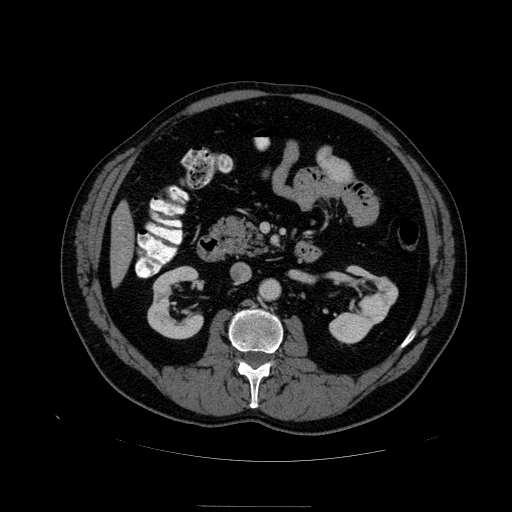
TECHNIQUE: Axial slice of a contrast-enhanced CT, soft-tissue window.
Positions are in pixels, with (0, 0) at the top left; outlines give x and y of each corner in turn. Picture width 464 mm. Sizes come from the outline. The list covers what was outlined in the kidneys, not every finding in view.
FINDINGS:
1. The right kidney is seen; <outline>176 267 192 267 198 274 193 282 183 280 173 286 169 298 175 302 176 308 179 310 197 303 190 310 201 312 203 323 197 333 189 338 166 337 152 328 147 321 147 310 153 298 153 283 162 273</outline>.
2. The left kidney is seen; <outline>355 265 376 276 386 276 396 286 398 294 385 319 373 325 361 340 348 344 334 338 329 332 329 323 333 319 334 313 338 314 347 310 350 300 355 299 357 306 360 299 357 291 343 282 345 275 352 275 346 271 346 267</outline>.